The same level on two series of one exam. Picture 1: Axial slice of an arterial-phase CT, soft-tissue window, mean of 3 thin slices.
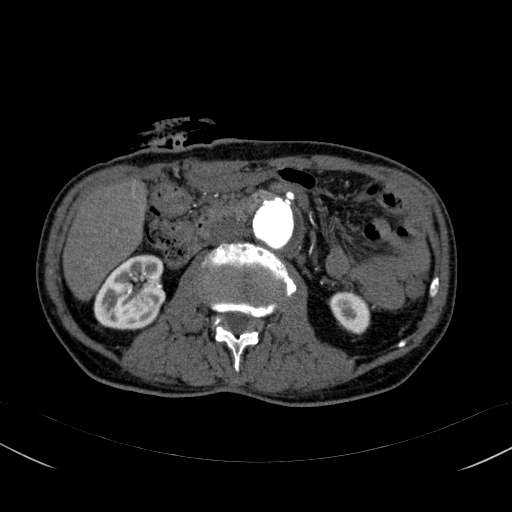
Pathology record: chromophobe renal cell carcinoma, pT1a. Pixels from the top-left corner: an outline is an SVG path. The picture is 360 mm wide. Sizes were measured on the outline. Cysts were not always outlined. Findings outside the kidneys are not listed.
FINDINGS:
1. The picture shows the right kidney, 6.2 × 4.4 cm; outline M136 255H154L159 257L163 267L160 282L164 298L155 319L137 329H116L100 324L94 313V303L99 289L111 271L119 264Z.
2. The picture shows the region outlined for the mass in the right kidney, outline M140 293H147L152 295L156 302L155 307L148 313H140L139 311H134L133 308V303L135 298Z.
3. Left kidney: 3.4 × 2.4 cm; outline M339 292H350L357 295L365 302L369 312V322L364 332L354 333L348 331L339 323L333 314L330 305V300L334 294Z.
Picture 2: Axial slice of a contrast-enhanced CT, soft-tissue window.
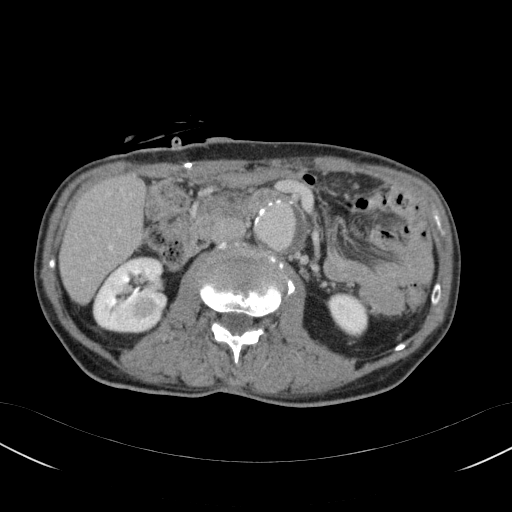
FINDINGS:
1. Right kidney: 6.2 × 4.7 cm; outline M150 257L158 259L163 269L162 291L166 301L156 325L148 330L136 333L112 331L99 326L93 315V305L99 289L109 274L132 258Z.
2. The picture shows the region outlined for the tumor in the middle part of the right kidney, outline M140 296H149L153 299L156 304L153 313L143 318L133 316L131 310L132 302Z.
3. The picture shows the left kidney, 3.5 × 2.4 cm; outline M337 293L351 294L366 307L368 321L366 330L361 335H349L342 332L335 323L327 305L328 299L332 294Z.